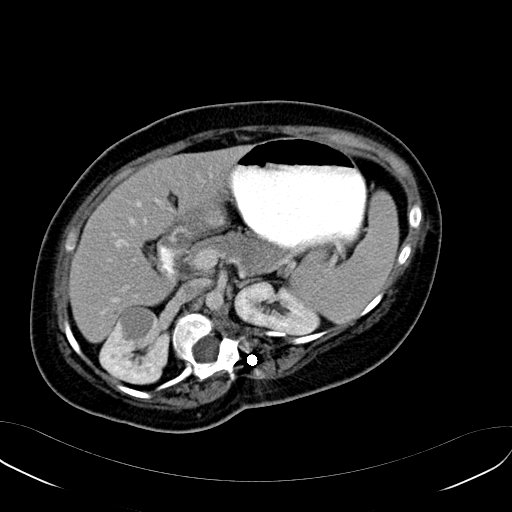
TECHNIQUE: Axial slice of a contrast-enhanced CT (venous phase), soft-tissue window.
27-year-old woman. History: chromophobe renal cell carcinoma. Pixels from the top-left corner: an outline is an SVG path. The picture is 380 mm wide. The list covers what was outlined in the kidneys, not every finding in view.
FINDINGS:
1. The right kidney is seen (55 × 49 mm); outline M156 317L168 341L167 361L160 377L150 383L137 384L110 375L101 366L99 355L117 322L123 338L138 342L147 338Z.
2. Tumor in the right kidney: 29 × 27 mm; outline M134 306L147 308L155 316L153 327L147 338L139 341L128 340L123 338L118 321L124 309Z.
3. Left kidney: 66 × 33 mm; outline M266 282L276 291L286 288L305 307L314 311L319 321L317 327L309 332L284 333L244 320L235 310V296L238 291L250 285Z.